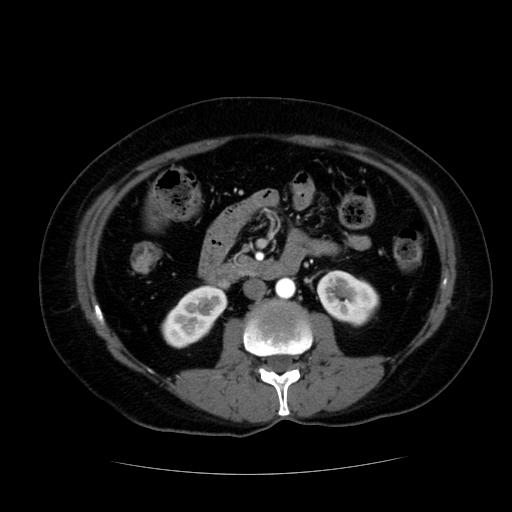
Axial slice of a contrast-enhanced CT, soft-tissue window (W 450, L 110).
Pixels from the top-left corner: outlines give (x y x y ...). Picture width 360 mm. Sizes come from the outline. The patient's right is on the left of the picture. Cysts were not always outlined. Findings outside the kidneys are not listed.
- Right kidney: 5.5 × 3.1 cm; outline (200 286 212 286 225 292 226 307 207 335 186 347 168 345 162 335 161 324 167 312 183 294)
- Left kidney: 4.6 cm in long axis; outline (339 270 366 280 379 296 379 305 370 320 361 325 354 325 327 314 317 292 322 275 328 271)